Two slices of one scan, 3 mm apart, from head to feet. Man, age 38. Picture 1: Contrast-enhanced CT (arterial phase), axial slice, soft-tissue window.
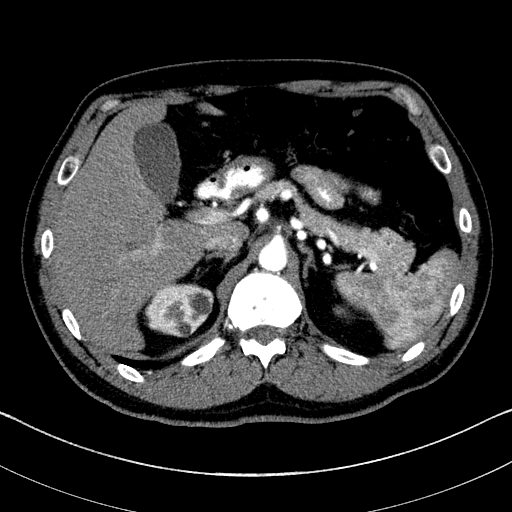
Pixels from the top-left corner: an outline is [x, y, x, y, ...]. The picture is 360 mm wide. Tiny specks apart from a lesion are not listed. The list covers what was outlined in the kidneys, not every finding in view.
FINDINGS:
1. Right kidney: 51 mm in long axis; outline [175, 284, 193, 284, 206, 288, 212, 293, 211, 309, 206, 320, 189, 335, 191, 325, 186, 321, 177, 325, 183, 336, 152, 330, 146, 323, 148, 320, 144, 310, 158, 290].
2. Left kidney: 13 mm in long axis; outline [338, 305, 345, 307, 350, 316, 339, 316, 335, 314, 334, 308].
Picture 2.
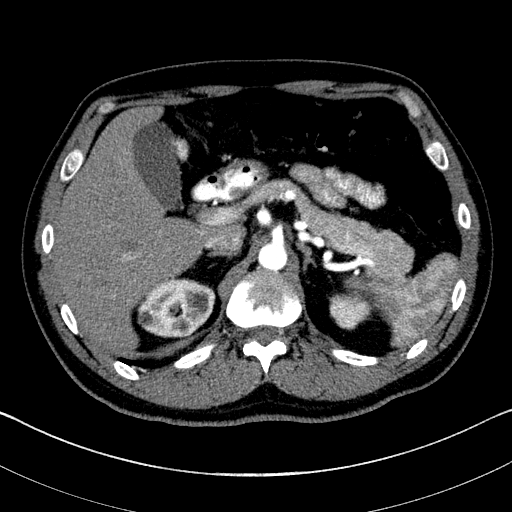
FINDINGS:
1. The right kidney is seen (58 mm in long axis); outline [190, 279, 213, 290, 214, 300, 211, 313, 190, 335, 156, 335, 146, 331, 138, 322, 138, 307, 148, 291, 166, 280].
2. The picture shows the left kidney, 30 mm in long axis; outline [336, 293, 357, 296, 367, 302, 370, 307, 370, 313, 367, 319, 359, 322, 353, 329, 341, 327, 337, 324, 330, 313, 331, 296].